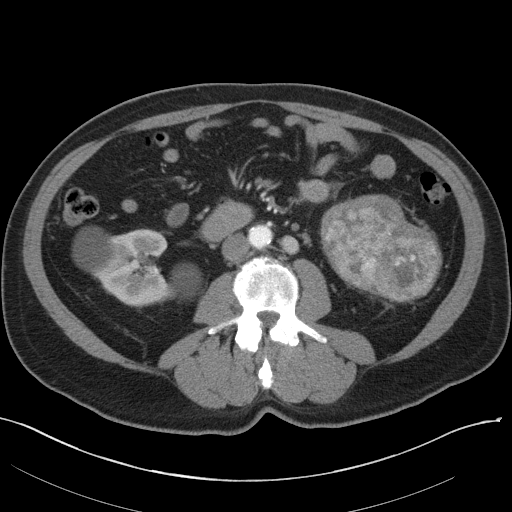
Picture 1: Axial slice of a contrast-enhanced CT, soft-tissue window.
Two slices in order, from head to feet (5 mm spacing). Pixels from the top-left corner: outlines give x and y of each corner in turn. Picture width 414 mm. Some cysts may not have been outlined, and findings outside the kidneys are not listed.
Right renal cyst (no. 1): 4.0 cm in long axis; <outline>89 226 100 228 110 235 116 246 114 259 106 268 94 275 78 266 72 255 77 234 83 227</outline>. The picture shows the right kidney, 7.1 × 6.4 cm; <outline>138 229 149 229 158 232 166 241 166 248 154 261 167 282 172 297 139 307 126 304 109 293 95 276 107 268 116 257 117 246 111 236</outline>. The picture shows a right renal cyst (no. 2), 3.1 × 3.0 cm; <outline>189 263 195 265 200 273 201 279 200 288 203 289 203 291 202 293 196 295 189 298 181 299 177 296 173 297 168 286 168 283 172 275 172 273 173 269 178 264</outline>. The picture shows a mass in the left kidney, 10.6 × 7.7 cm; <outline>366 195 384 195 397 200 407 222 434 233 441 252 439 272 428 293 413 300 397 301 347 285 332 267 323 249 320 232 324 212 347 199</outline>.
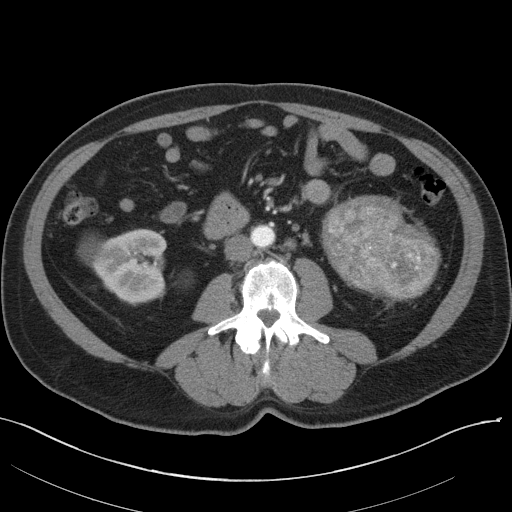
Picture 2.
The picture shows the edge of the right renal cyst (no. 1), 2.6 × 2.4 cm; <outline>92 235 98 239 105 240 104 246 108 250 108 254 107 256 96 261 92 266 82 260 77 250 78 249 84 237</outline>. Right kidney: 6.5 × 6.2 cm; <outline>136 229 152 230 163 237 166 244 161 272 164 293 159 298 130 303 105 287 92 267 109 255 105 246 107 239</outline>. Mass in the left kidney: 10.2 cm in long axis; <outline>361 196 383 196 397 200 402 207 404 222 425 227 439 250 440 262 427 290 414 298 394 300 348 285 329 263 321 236 327 212 337 204</outline>.
Pathology of the mass in the left kidney: renal cell carcinoma of the clear cell type.